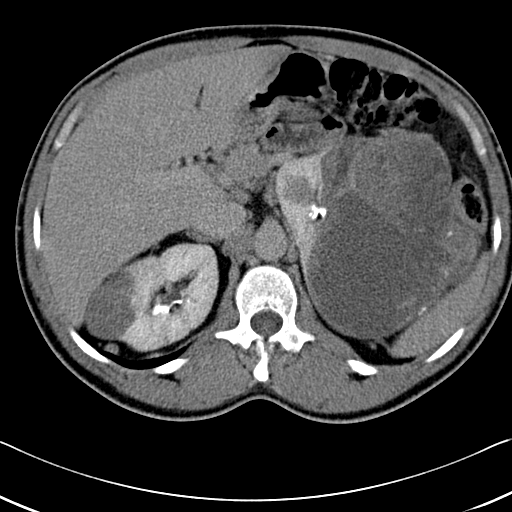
Contrast-enhanced CT (delayed phase), axial slice, soft-tissue window (W 300, L 70).
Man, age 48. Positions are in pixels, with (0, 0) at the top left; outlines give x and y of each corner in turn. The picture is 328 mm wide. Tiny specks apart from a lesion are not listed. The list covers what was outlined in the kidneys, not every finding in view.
Right kidney: 84 × 60 mm; <outline>180 243 204 243 211 246 217 260 218 284 211 308 205 320 180 340 156 350 139 351 119 340 136 321 140 309 135 276 122 267 149 255 158 256 167 248</outline>. Left renal mass (part 1 of 2): 26 × 22 mm; <outline>287 174 306 174 317 180 319 185 313 203 302 206 289 203 281 198 283 180</outline>. A left renal mass (part 2 of 2) is seen (141 × 111 mm); <outline>397 128 430 133 446 154 450 166 453 186 459 191 467 219 479 236 480 245 477 255 463 278 446 288 436 301 404 327 392 334 367 340 343 334 330 326 312 302 302 266 309 253 315 225 327 212 321 175 321 157 317 153 345 138 375 137 385 129</outline>. The picture shows the left kidney, <outline>315 153 320 157 326 212 314 225 308 253 302 265 299 250 281 210 276 179 277 172 286 161</outline>.
Pathology of the left renal mass: papillary RCC.